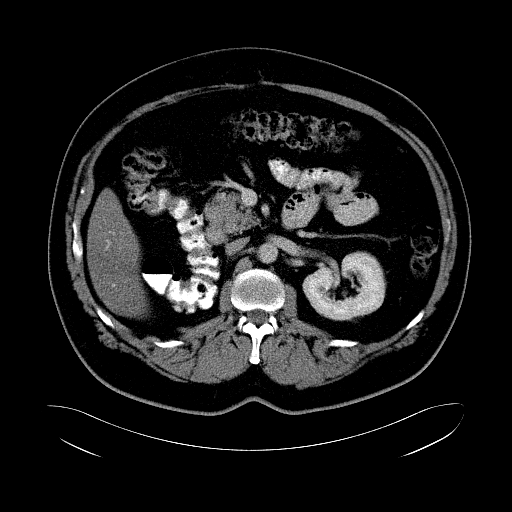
Venous-phase CT, axial slice, soft-tissue window (W 300, L 70).
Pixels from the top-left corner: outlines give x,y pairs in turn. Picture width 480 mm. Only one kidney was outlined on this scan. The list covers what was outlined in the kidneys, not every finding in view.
[{"finding": "left kidney", "details": "7.9 × 6.6 cm", "outline": "(356,251,371,254,381,266,385,279,385,292,381,305,370,313,348,320,334,320,317,313,302,289,306,275,320,266,328,266,334,262,340,268,342,258)"}]